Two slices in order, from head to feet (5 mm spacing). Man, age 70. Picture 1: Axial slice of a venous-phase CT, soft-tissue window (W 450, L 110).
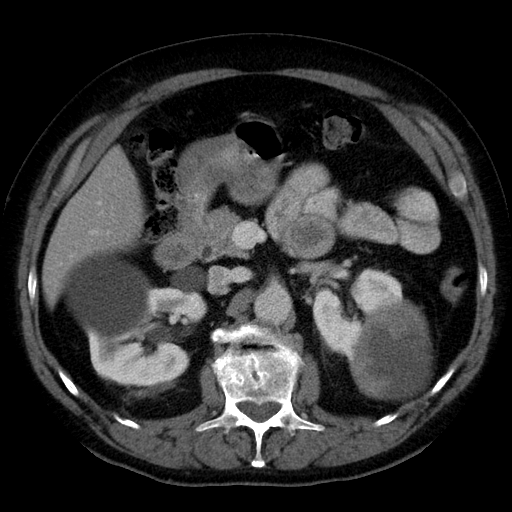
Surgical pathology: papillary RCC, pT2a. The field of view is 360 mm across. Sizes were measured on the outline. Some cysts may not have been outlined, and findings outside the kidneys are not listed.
| Finding | Details |
|---|---|
| Cyst in the right kidney (no. 1) | 63 × 57 mm |
| Right kidney | – |
| Cyst in the right kidney (no. 2) | 26 × 19 mm |
| Left kidney | – |
| Left renal mass | 74 mm in long axis |
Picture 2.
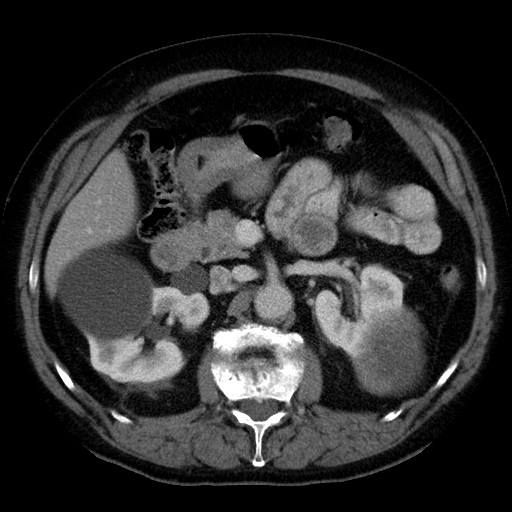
| Finding | Details |
|---|---|
| Cyst in the right kidney (no. 1) | 70 × 62 mm |
| Right kidney | – |
| Cyst in the right kidney (no. 2) | 27 mm in long axis |
| Left kidney | – |
| Left renal mass | 66 × 51 mm |